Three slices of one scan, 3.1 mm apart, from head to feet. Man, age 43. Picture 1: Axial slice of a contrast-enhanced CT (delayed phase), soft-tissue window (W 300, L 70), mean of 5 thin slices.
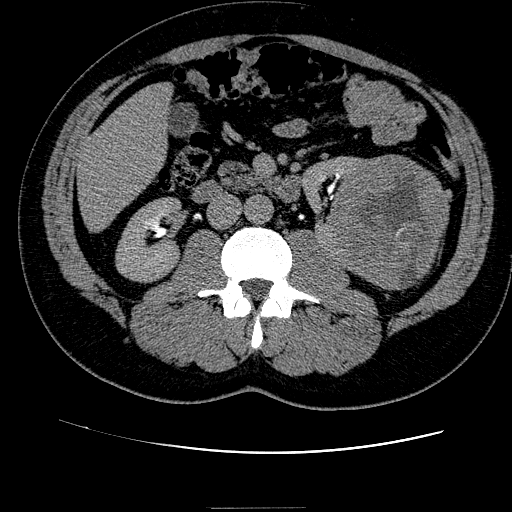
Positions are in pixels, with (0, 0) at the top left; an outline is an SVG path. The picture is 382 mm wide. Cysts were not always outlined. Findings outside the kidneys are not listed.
Right kidney: 7.0 × 4.7 cm, mean 90 HU; outline M168 196L178 199L185 217L174 238L179 249L175 266L163 277L151 281L133 280L121 274L116 266V251L131 216L155 199Z. The left kidney is seen (about 85 HU); outline M340 156L360 158L343 171L331 202L329 201L330 204L325 208V220L321 235L317 238L315 213L302 184L305 170L318 162Z. The picture shows a tumor in the left kidney, 10.5 × 10.3 cm, averaging 50 HU; outline M388 154L402 155L435 175L443 189L450 195L447 223L429 271L405 289L391 291L382 289L340 265L321 247L317 240L322 235L330 205L344 170L360 159Z.
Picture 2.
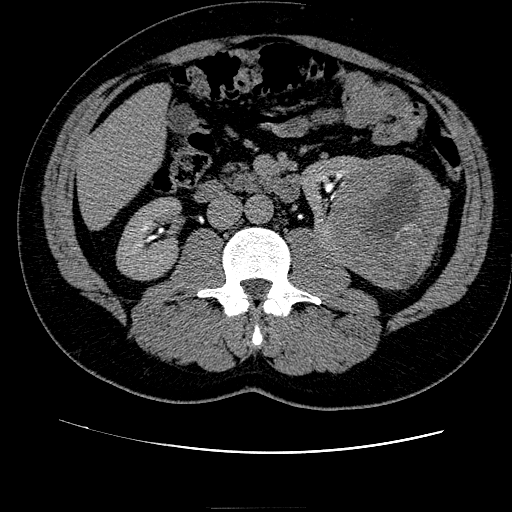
The right kidney is seen (6.9 × 4.5 cm, averaging 80 HU); outline M157 198H176L180 202V213L184 220L176 235L178 253L173 264L163 274L149 279H136L122 273L117 265L116 253L124 229L131 217L144 205Z. Left kidney: about 85 HU; outline M338 156L360 158L345 170L327 208L322 230L317 236L314 230V214L302 188L303 171L320 160Z. A tumor in the left kidney is seen (10.3 × 10.2 cm, about 50 HU); outline M384 155H399L409 158L429 170L442 189L448 194L447 218L430 263L423 274L405 289L387 290L372 283L337 262L332 254L320 246L317 237L319 236L334 195L346 170L361 159Z.
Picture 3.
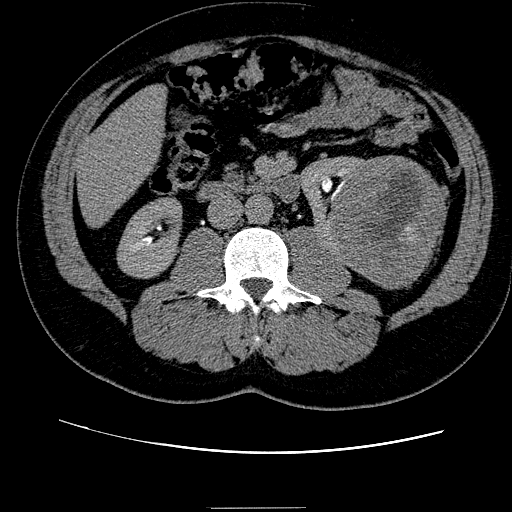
Right kidney: 6.7 cm in long axis, about 85 HU; outline M161 197L176 198L182 207V222L177 251L172 262L157 275L136 277L125 273L118 264L117 250L129 220L151 201Z. Left kidney: about 90 HU; outline M339 156L360 158L345 173L318 235L302 189V171L319 159Z. The picture shows a tumor in the left kidney, 10.2 cm in long axis, mean 50 HU; outline M394 155L408 158L429 171L446 196V213L442 232L436 240L427 266L410 286L391 290L385 289L338 261L321 245L317 236L324 228L333 197L345 172L362 159Z.
The tumor in the left kidney proved to be clear cell renal cell carcinoma.